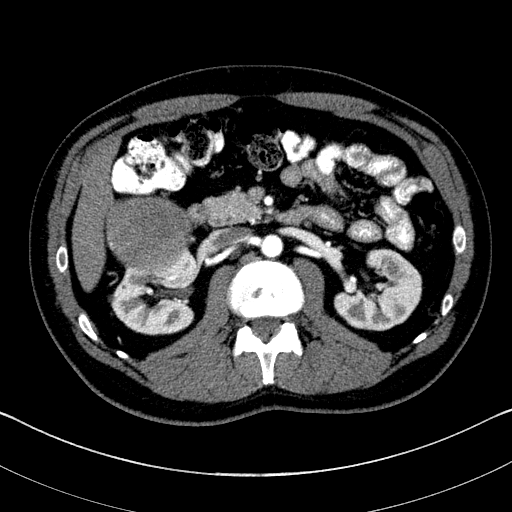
Picture 1: Contrast-enhanced CT (arterial phase), axial slice, soft-tissue window (W 300, L 70).
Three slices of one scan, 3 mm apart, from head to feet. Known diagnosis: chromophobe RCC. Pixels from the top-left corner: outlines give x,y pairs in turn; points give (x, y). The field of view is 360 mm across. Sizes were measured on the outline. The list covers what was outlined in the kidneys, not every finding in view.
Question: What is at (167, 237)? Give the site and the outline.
Answer: Mass in the right kidney, 63 mm in long axis, about 60 HU; outline (159,196,171,200,185,210,192,224,193,239,171,267,148,272,126,267,117,259,107,240,107,217,117,200).
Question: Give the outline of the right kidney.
Answer: Outline (189,250,198,267,187,304,193,315,190,323,181,330,163,334,145,334,130,329,116,316,111,303,114,299,112,295,121,281,125,268,149,273,171,267,183,252), 69 mm in long axis.
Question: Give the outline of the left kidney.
Answer: Outline (375,250,389,250,399,254,418,271,421,281,419,300,410,315,384,330,356,327,343,319,335,306,336,295,339,293,360,294,377,300,391,285,379,269,369,266,367,261,369,252).
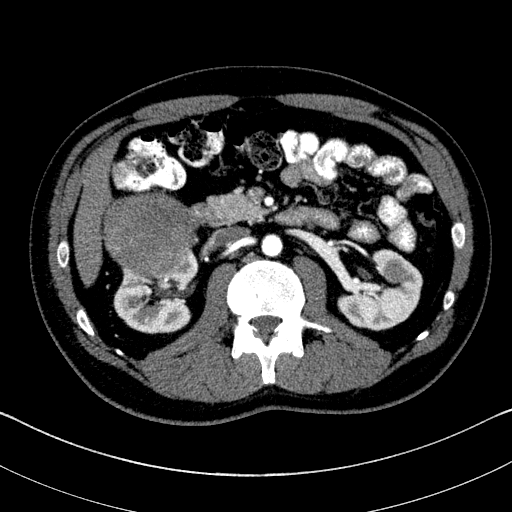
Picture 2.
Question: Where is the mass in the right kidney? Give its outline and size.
Answer: Outline (160,191,188,208,196,225,197,241,174,271,161,275,136,274,119,266,107,250,103,237,104,214,118,198), 68 mm in long axis, averaging 60 HU.
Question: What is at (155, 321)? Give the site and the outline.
Answer: Right kidney, 69 × 57 mm; outline (190,251,193,252,197,261,197,271,192,280,192,289,185,296,185,303,190,313,186,325,171,332,147,333,133,329,117,316,113,301,114,294,122,283,123,269,137,275,162,276,175,271).
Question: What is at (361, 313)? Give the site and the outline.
Answer: Left kidney; outline (388,250,400,255,419,272,421,285,418,301,409,316,385,329,373,330,355,325,342,313,338,300,341,296,364,293,377,298,384,290,395,286,379,271,372,258,375,252).
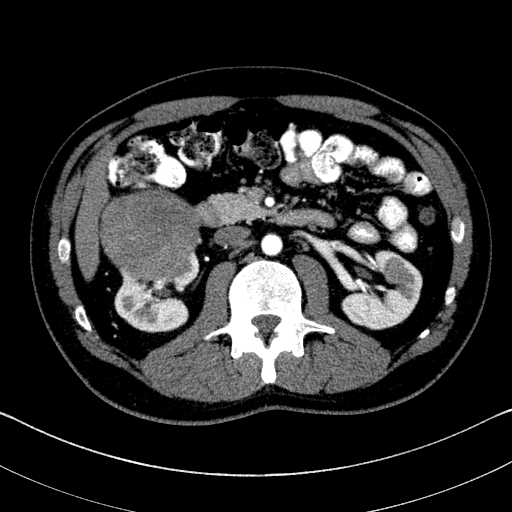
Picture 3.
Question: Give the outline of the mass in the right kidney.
Answer: Outline (160,188,177,195,193,208,198,219,197,229,201,240,185,266,176,275,166,278,140,279,120,271,104,253,100,236,101,215,115,197), 73 mm in long axis, averaging 60 HU.
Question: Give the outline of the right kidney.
Answer: Outline (195,253,198,271,194,282,181,292,172,284,166,286,173,297,185,303,188,311,185,322,172,330,149,332,138,329,118,315,114,301,123,280,120,272,139,280,167,279,180,272).
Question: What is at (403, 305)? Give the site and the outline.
Answer: Left kidney; outline (387,251,411,262,419,272,421,278,419,297,410,314,402,321,381,329,372,329,352,322,344,313,342,302,347,295,356,292,367,292,381,299,386,290,395,288,395,285,387,281,374,256,378,252).